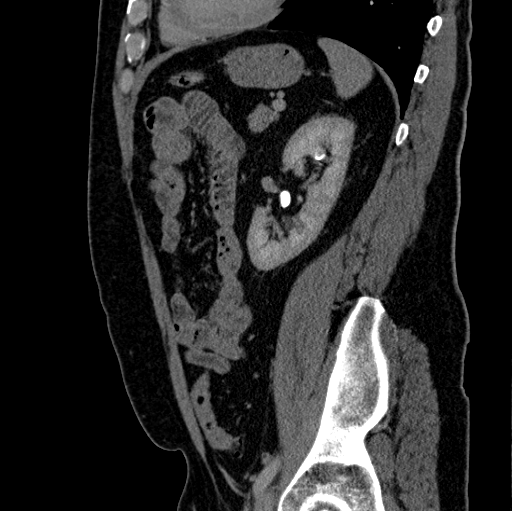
Sagittal reformat of a delayed-phase CT, soft-tissue window (W 450, L 110).
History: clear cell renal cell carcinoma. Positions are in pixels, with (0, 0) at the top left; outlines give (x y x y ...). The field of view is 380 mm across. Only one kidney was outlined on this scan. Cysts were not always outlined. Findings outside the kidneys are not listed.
| Finding | Details | Position |
|---|---|---|
| Left kidney (part 1 of 2) | – | outline (275 185 280 190 289 190 291 195 290 205 285 207 280 206 279 194 272 190) |
| Left kidney (part 2 of 2) | about 120 HU | outline (337 114 353 121 355 126 354 138 343 186 319 234 307 248 282 265 271 270 258 270 251 261 246 240 255 206 266 206 268 201 271 201 271 214 285 232 282 217 295 215 301 206 297 204 297 196 304 197 305 190 302 187 306 179 313 172 318 174 318 179 324 168 321 165 319 169 314 169 316 164 312 162 311 157 307 155 305 175 295 175 291 169 284 173 282 169 282 155 287 141 300 125 314 115) |